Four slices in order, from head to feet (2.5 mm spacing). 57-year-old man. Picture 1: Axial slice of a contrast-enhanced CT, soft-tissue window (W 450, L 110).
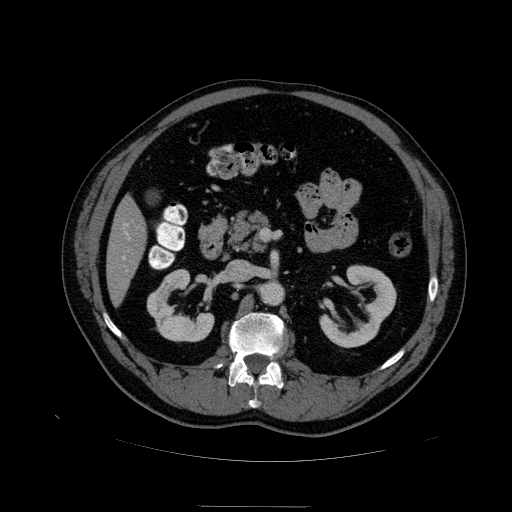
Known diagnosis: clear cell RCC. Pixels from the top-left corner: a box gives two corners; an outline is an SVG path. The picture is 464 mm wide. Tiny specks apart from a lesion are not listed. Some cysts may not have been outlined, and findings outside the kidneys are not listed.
| Finding | Details | Position |
|---|---|---|
| Right kidney | – | outline M177 269L189 272L188 285L193 287L184 295V290L171 291L168 304L176 305V312L180 311L193 318L197 314L198 304L204 302L208 305V311L214 318L208 335L199 341L177 342L162 337L147 310V297L160 285L165 275Z |
| Left kidney | – | outline M357 264L376 268L391 279L396 290L394 307L382 321L376 335L367 343L357 347H341L329 340L320 328V315L324 313L331 316L326 308L333 303L348 332L354 328L353 317L367 321L366 315L358 306L357 296L342 285L344 281L349 284L346 272L350 266Z |
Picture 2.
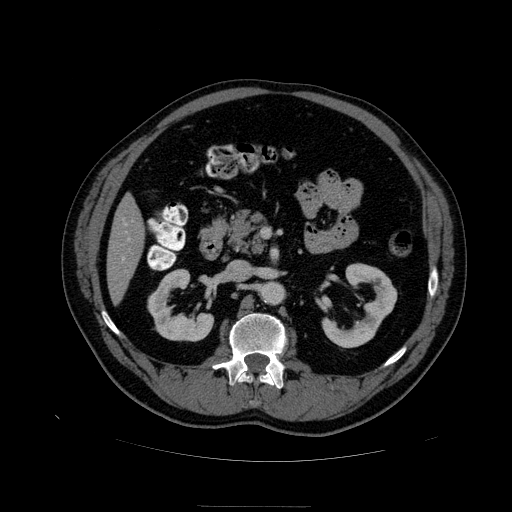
| Finding | Details | Position |
|---|---|---|
| Right kidney | – | outline M176 269L189 272V281L184 289L177 287L171 291L166 303L173 305L172 314L182 313L188 316L199 303V309L195 314L203 312L213 315L212 329L205 338L197 341L172 340L161 336L156 331L147 309L148 296L155 290L163 276Z |
| Left kidney (part 1 of 2) | – | box x1=325 y1=305 x2=332 y2=312 |
| Left kidney (part 2 of 2) | – | outline M354 263L376 267L391 279L396 289V302L393 309L382 320L374 336L367 343L357 347H340L326 337L321 326V320L327 315L329 318L335 320L339 327L343 326L349 329L354 320L362 319L365 314L363 305L357 306L360 300L354 293L362 296L366 302L374 299L376 294L371 284L366 282L359 284L357 289H353L345 276V270L348 265Z |
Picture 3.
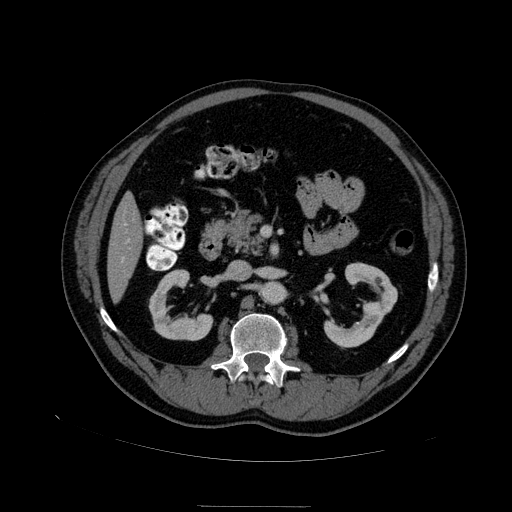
| Finding | Details | Position |
|---|---|---|
| Right kidney | – | outline M182 269L189 273V280L184 287L173 286L168 291L165 303L170 305L168 314L172 318L183 314L191 316L198 305L195 315L204 313L212 315L213 323L203 338L196 340L165 338L154 329L148 307L149 300L159 281L167 273Z |
| Left kidney | – | outline M361 262L386 273L396 287L397 299L371 338L355 347H340L324 333V321L329 319L326 313L329 311L336 323L349 328L362 317L363 302L359 299H377L376 292L367 283L359 281L353 287L345 278L344 272L348 264Z |
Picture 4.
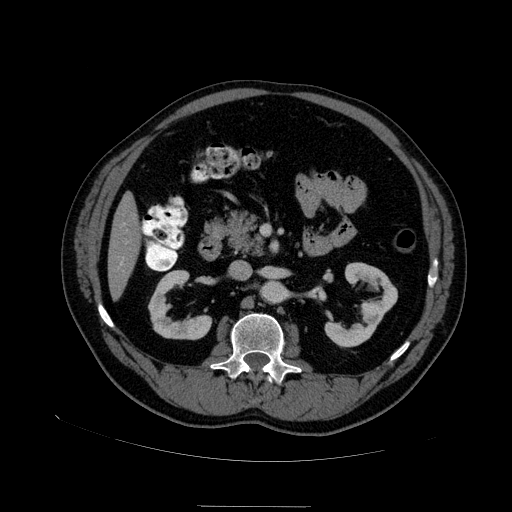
| Finding | Details | Position |
|---|---|---|
| Right kidney | – | outline M184 270L189 273V277L184 285L166 293L170 307L166 314L173 320H183L188 315H210L211 325L201 338H165L152 328L147 306L157 282L168 272Z |
| Left kidney | – | outline M363 262L385 273L396 287L397 299L367 340L356 346L340 347L324 331L329 311L334 321L342 322L347 328L362 319L355 305L361 304L362 300L382 295L380 286L378 291L368 290L367 283L359 280L352 285L346 280L344 271L348 263Z |